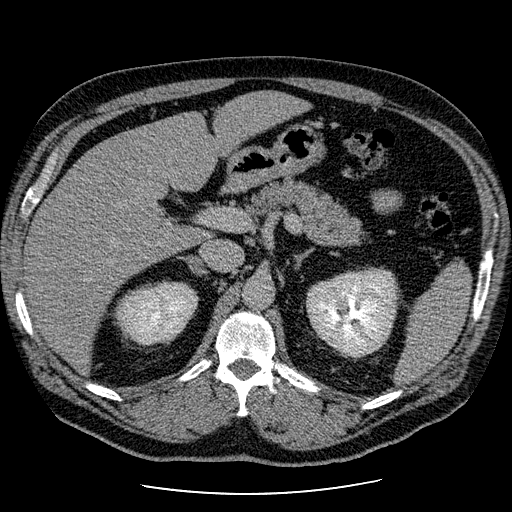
Picture 1: Axial slice of a delayed-phase CT, soft-tissue window (W 360, L 60).
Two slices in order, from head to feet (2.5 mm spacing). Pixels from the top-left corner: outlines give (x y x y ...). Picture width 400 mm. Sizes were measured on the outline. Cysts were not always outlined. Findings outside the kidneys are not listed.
[{"finding": "right kidney", "details": "6.9 × 5.0 cm, mean 120 HU", "outline": "(162 280 180 281 188 283 197 292 199 299 193 316 180 334 168 343 139 345 123 338 115 323 113 314 117 300 129 290)"}, {"finding": "left kidney", "details": "7.7 × 7.0 cm", "outline": "(369 267 383 267 395 274 399 291 391 332 386 343 371 353 357 358 344 356 320 339 312 328 306 311 306 293 312 285 332 276)"}]
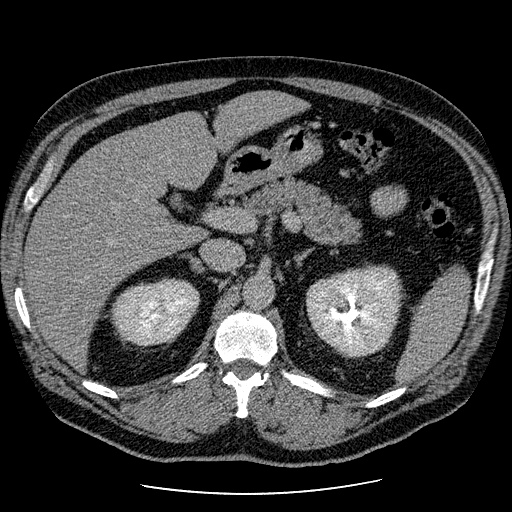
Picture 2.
[{"finding": "right kidney", "details": "7.3 × 5.1 cm, averaging 130 HU", "outline": "(164 277 174 277 188 281 198 290 200 299 196 312 180 335 169 343 144 347 125 342 119 337 111 321 110 310 116 297 128 287 141 282 152 283)"}, {"finding": "left kidney", "details": "8.0 cm in long axis", "outline": "(368 265 387 265 396 271 401 285 397 320 385 347 358 357 344 356 320 339 311 327 306 309 306 292 316 280)"}]